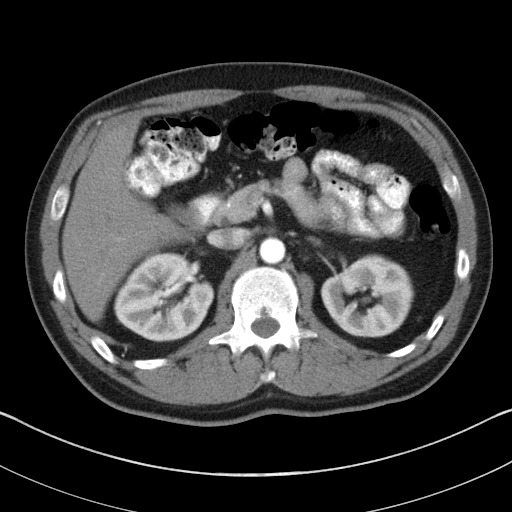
Picture 1: Axial slice of an arterial-phase CT, soft-tissue window (W 400, L 50).
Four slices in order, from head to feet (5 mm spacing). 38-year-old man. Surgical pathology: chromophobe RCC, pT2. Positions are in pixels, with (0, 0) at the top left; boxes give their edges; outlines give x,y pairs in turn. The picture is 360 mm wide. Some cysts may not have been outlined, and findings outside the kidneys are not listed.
FINDINGS:
1. The right kidney is seen (71 × 62 mm); outline (161,253,175,253,192,263,198,275,211,286,213,298,204,319,190,334,172,340,147,339,117,320,114,309,115,296,128,275,144,259).
2. Left kidney: 65 mm in long axis; outline (372,255,380,256,398,264,409,277,413,292,410,307,402,322,393,331,380,336,353,335,343,331,328,313,322,300,322,286,326,278,356,260).
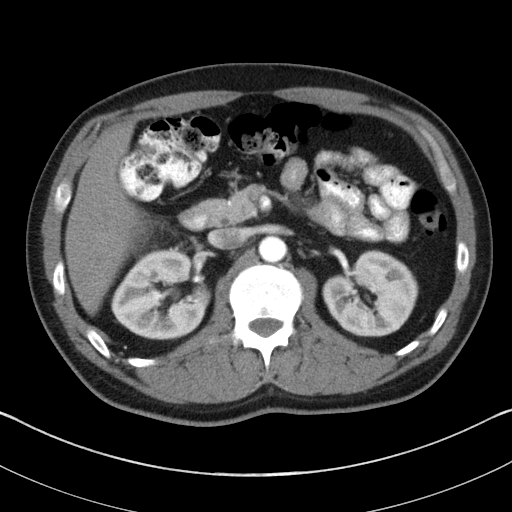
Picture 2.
FINDINGS:
1. The outer part of the mass in the right kidney is seen (8 mm in long axis); box (left=134, top=230, right=143, bottom=238).
2. The picture shows the right kidney, 71 × 63 mm; outline (175,248,190,257,199,279,210,293,203,318,192,332,176,338,155,339,135,334,113,314,113,294,133,263,152,251).
3. The left kidney is seen (67 mm in long axis, mean 125 HU); outline (369,251,387,254,403,263,411,271,417,286,415,302,409,316,398,330,378,336,357,335,343,329,328,310,322,292,327,279,342,273,352,266,360,255).
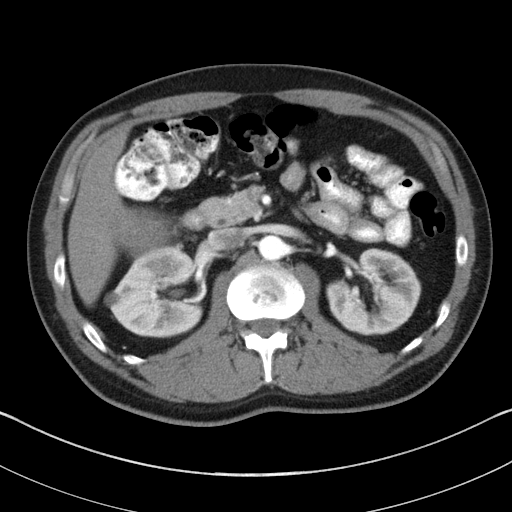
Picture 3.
FINDINGS:
1. Right renal cyst: 12 mm in long axis, mean 25 HU; outline (112,291,118,293,119,299,117,303,109,306,104,302,104,298,107,293).
2. The picture shows the outer part of the mass in the right kidney, 44 × 33 mm; outline (136,208,147,208,169,216,175,221,176,229,171,244,137,257,132,257,119,246,115,238,116,229,129,210).
3. The right kidney is seen (70 × 62 mm); outline (176,245,193,260,197,283,191,278,180,287,185,290,184,296,191,295,198,290,201,317,190,330,171,336,143,336,129,331,112,313,110,307,120,298,113,290,134,258).
4. Left kidney: 67 × 60 mm; outline (370,248,400,256,409,264,420,286,412,315,395,330,385,333,364,334,347,329,333,315,326,293,327,285,345,279,348,284,357,286,367,309,375,307,372,286,367,280,356,273,349,278,346,275,360,255).
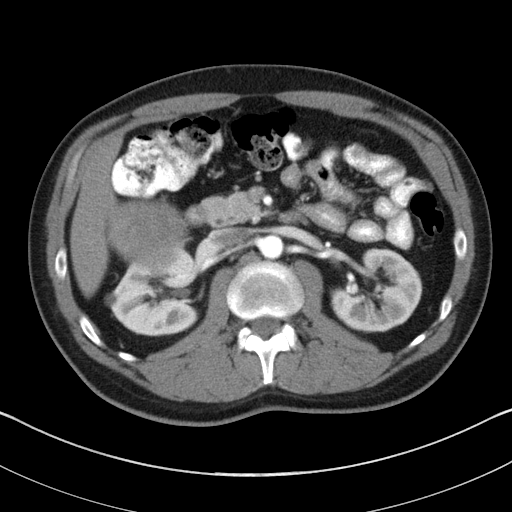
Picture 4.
FINDINGS:
1. A right renal cyst is seen (10 mm in long axis, averaging 20 HU); outline (112,292,117,295,117,299,115,304,108,305,104,299,107,294).
2. A mass in the right kidney is seen (56 mm in long axis, mean 60 HU); outline (159,200,181,213,187,233,183,245,178,248,171,263,152,271,128,262,113,250,108,235,109,221,120,204).
3. The right kidney is seen (70 mm in long axis); outline (178,248,185,248,198,271,188,287,188,297,193,300,191,304,197,312,196,321,186,330,172,334,152,336,128,330,114,316,110,306,117,302,118,296,113,290,128,264,135,263,156,272,175,259).
4. The left kidney is seen (65 mm in long axis, averaging 115 HU); outline (372,248,393,251,410,262,419,277,421,291,416,306,403,323,388,330,368,332,353,329,335,314,331,301,332,290,343,287,348,277,353,275,360,292,369,296,375,307,379,307,379,301,372,295,376,286,388,284,388,278,381,268,372,277,366,277,355,269,362,265,364,254).